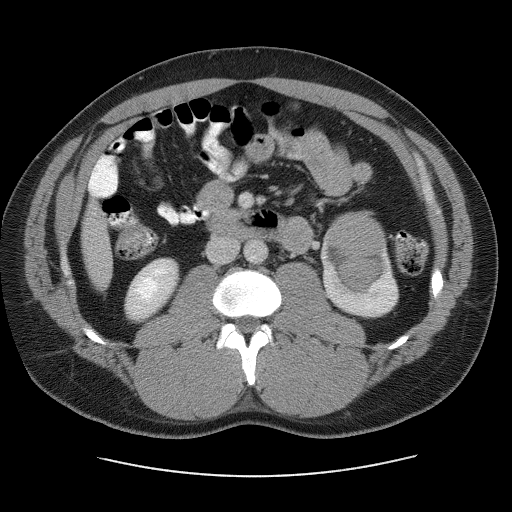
Picture 1: Contrast-enhanced CT, axial slice, soft-tissue window (W 400, L 40).
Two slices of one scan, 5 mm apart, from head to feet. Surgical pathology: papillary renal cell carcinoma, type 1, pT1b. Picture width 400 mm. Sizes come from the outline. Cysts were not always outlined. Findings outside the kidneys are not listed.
The right kidney is seen (6.0 × 3.3 cm). The picture shows a left renal mass, 5.9 × 5.1 cm, averaging 60 HU. Left kidney: averaging 125 HU.
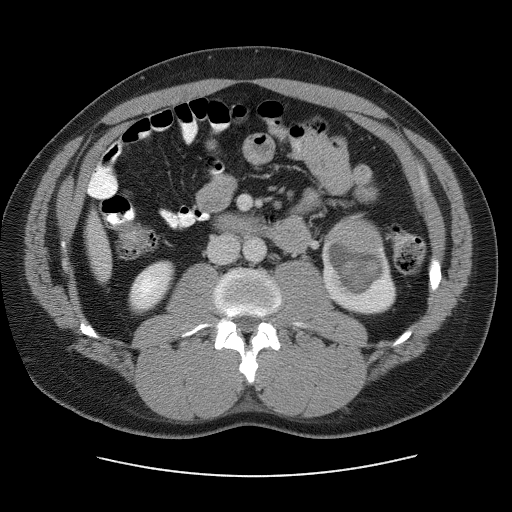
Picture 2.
The picture shows the right kidney, 4.9 × 2.7 cm. The picture shows a left renal mass, 5.4 × 4.6 cm, about 50 HU. Left kidney.